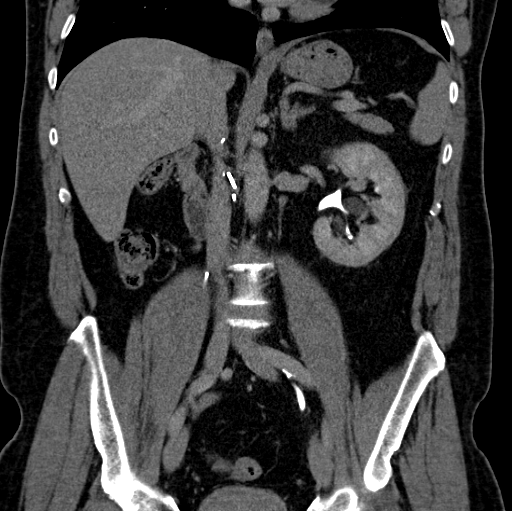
Coronal reformat of a contrast-enhanced CT (delayed phase), soft-tissue window.
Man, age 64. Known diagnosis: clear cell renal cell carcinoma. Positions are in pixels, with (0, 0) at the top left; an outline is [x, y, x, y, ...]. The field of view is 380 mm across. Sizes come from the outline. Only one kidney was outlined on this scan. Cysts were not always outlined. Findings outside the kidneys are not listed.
[{"finding": "left kidney", "details": "9.4 cm in long axis", "outline": "[364, 141, 384, 151, 398, 172, 406, 191, 404, 216, 399, 233, 389, 247, 365, 265, 347, 266, 321, 254, 311, 232, 318, 217, 330, 215, 348, 222, 353, 235, 358, 232, 358, 216, 353, 213, 346, 218, 337, 207, 324, 208, 327, 194, 348, 179, 340, 171, 327, 168, 329, 158, 325, 152, 345, 143]"}]